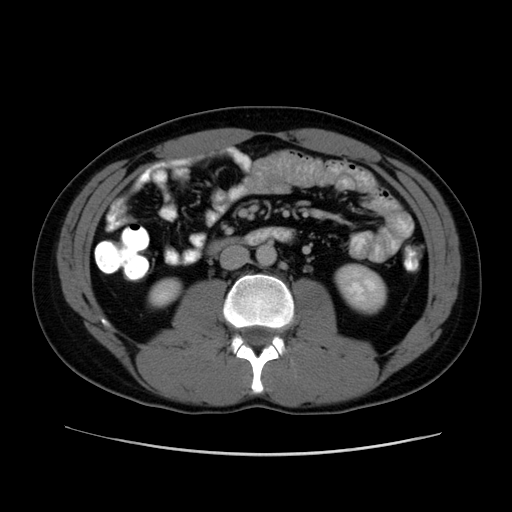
Picture 1: Axial slice of a contrast-enhanced CT, soft-tissue window (W 450, L 110).
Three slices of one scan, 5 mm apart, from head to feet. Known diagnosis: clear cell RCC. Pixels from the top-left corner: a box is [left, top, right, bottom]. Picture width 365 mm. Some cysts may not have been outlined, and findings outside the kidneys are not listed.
- Right kidney: 3.0 × 1.9 cm; box [146, 277, 183, 309]
- Left kidney: 4.3 × 3.2 cm; box [333, 263, 387, 315]
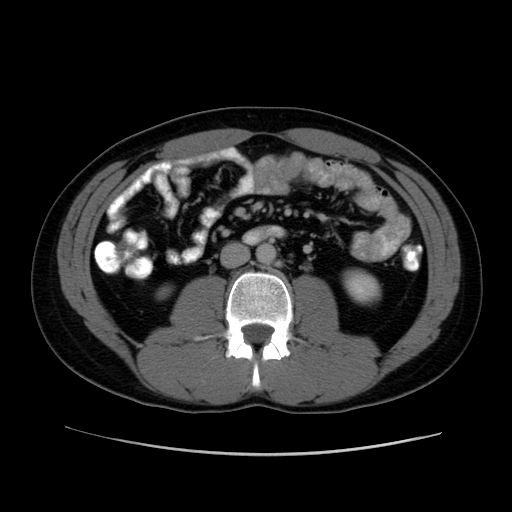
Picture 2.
- Right kidney: 1.4 × 0.9 cm; box [156, 284, 173, 299]
- Left kidney: 3.4 × 2.3 cm; box [342, 268, 381, 305]
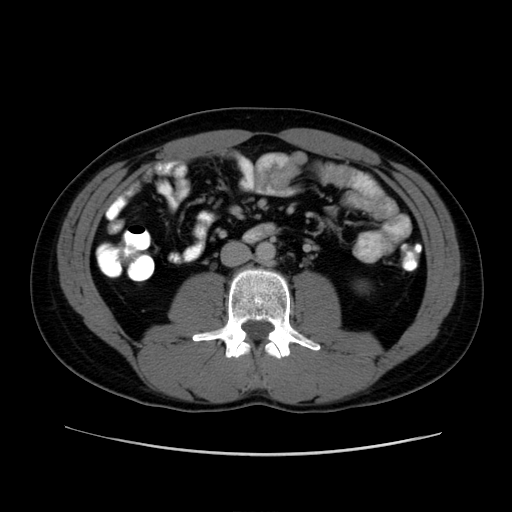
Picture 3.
- Left kidney: 0.8 × 0.6 cm; box [357, 281, 367, 290]